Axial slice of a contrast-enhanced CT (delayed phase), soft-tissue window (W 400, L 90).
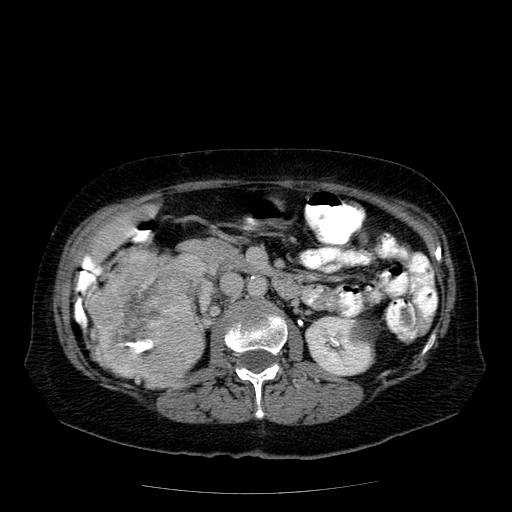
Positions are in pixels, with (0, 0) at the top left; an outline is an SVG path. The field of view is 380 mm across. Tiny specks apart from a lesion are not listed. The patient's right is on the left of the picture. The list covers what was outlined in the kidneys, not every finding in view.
Right kidney: 40 × 27 mm; outline M101 340L110 344L117 340L148 343L152 348L136 369L138 375L125 377L114 373L104 364L99 347Z. A mass in the right kidney is seen (108 mm in long axis, mean 120 HU); outline M154 248L160 255L173 257L192 279L195 318L203 332L204 346L200 357L175 386L148 387L138 374L137 368L153 349L151 344L117 339L110 343L102 339L98 346L97 329L89 315L87 301L106 282L121 255L131 249Z. The left kidney is seen (55 × 44 mm, about 180 HU); outline M325 316L354 319L349 329V340L354 345H371V365L364 371L351 375H338L325 371L310 354L305 337L307 328Z. The picture shows a cyst in the left kidney, 23 mm in long axis; outline M358 318L368 319L373 321L375 323L377 329L376 338L372 345L366 343L355 344L351 342L349 335L350 329L355 320Z.
The mass in the right kidney proved to be clear cell renal cell carcinoma.